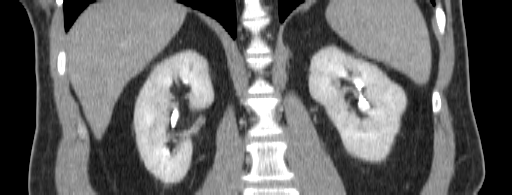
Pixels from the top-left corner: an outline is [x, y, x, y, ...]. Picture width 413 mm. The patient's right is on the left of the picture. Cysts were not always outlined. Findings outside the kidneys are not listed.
FINDINGS:
1. The picture shows the right kidney, 112 × 60 mm; outline [179, 50, 195, 50, 206, 59, 214, 98, 202, 111, 203, 122, 191, 137, 189, 169, 180, 181, 168, 185, 154, 178, 140, 159, 133, 125, 135, 102, 140, 87, 157, 62].
2. The picture shows the left kidney, 104 mm in long axis; outline [332, 43, 347, 52, 373, 62, 399, 84, 405, 93, 406, 104, 399, 131, 389, 153, 378, 163, 359, 160, 345, 151, 335, 126, 309, 91, 308, 78, 312, 56, 324, 46].
Coronal reformat of a contrast-enhanced CT, soft-tissue window (W 400, L 40).